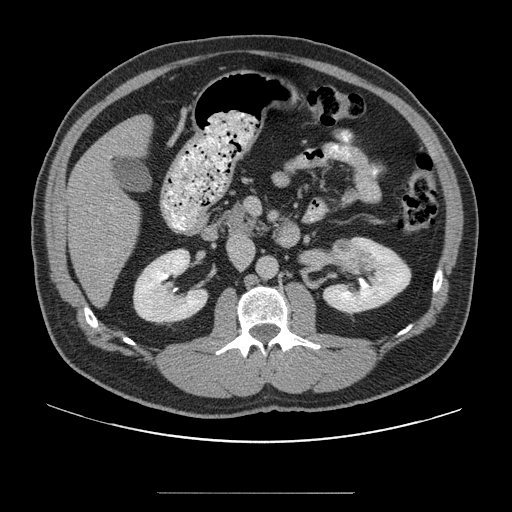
Picture 1: Contrast-enhanced CT, axial slice, soft-tissue window (W 400, L 40).
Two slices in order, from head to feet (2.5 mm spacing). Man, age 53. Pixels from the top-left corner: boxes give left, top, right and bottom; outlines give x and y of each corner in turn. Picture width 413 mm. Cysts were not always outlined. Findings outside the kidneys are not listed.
[{"finding": "right kidney", "details": "66 × 57 mm, mean 145 HU", "outline": "<outline>179 248 187 250 193 265 174 279 178 287 176 293 184 293 202 281 208 296 205 305 190 317 171 323 158 324 142 319 133 303 134 287 140 273 153 259</outline>"}, {"finding": "left kidney (part 1 of 2)", "details": "11 mm in long axis", "box": "<box>325 272 337 279</box>"}, {"finding": "left kidney (part 2 of 2)", "details": "averaging 145 HU", "outline": "<outline>364 237 396 252 410 269 411 277 403 291 376 308 352 313 339 311 327 304 323 292 325 287 351 283 357 288 354 275 347 276 345 273 356 274 365 270 372 254 352 238</outline>"}, {"finding": "mass in the left kidney", "details": "36 × 28 mm, about 90 HU", "outline": "<outline>355 239 371 253 364 271 356 273 339 271 337 266 328 263 328 252 336 240</outline>"}]
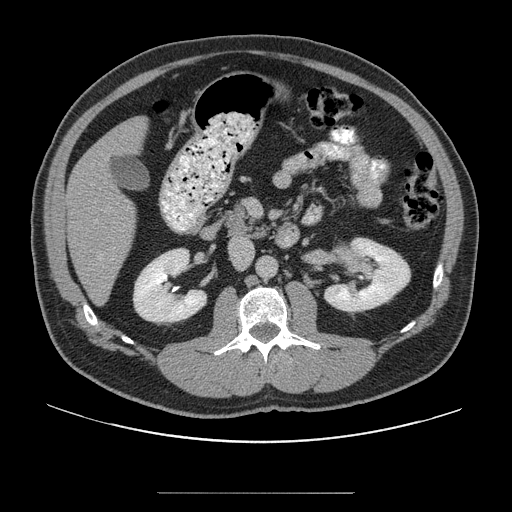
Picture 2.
[{"finding": "right kidney", "details": "67 mm in long axis, mean 150 HU", "outline": "<outline>180 247 187 249 193 266 168 279 179 285 178 294 199 288 201 282 201 287 206 294 205 306 188 318 174 323 156 324 144 320 135 311 133 304 134 285 140 271 166 251</outline>"}, {"finding": "mass in the left kidney", "details": "30 × 23 mm, about 80 HU", "outline": "<outline>339 241 352 242 360 249 364 260 356 271 349 271 335 263 329 262 328 255</outline>"}, {"finding": "left kidney", "outline": "<outline>363 237 390 247 404 259 411 274 409 282 389 302 372 309 349 312 338 310 325 300 325 288 335 283 329 274 337 274 338 282 346 284 357 279 347 275 345 269 356 271 365 261 358 246 351 241 352 238</outline>"}]
The mass in the left kidney proved to be clear cell renal cell carcinoma.